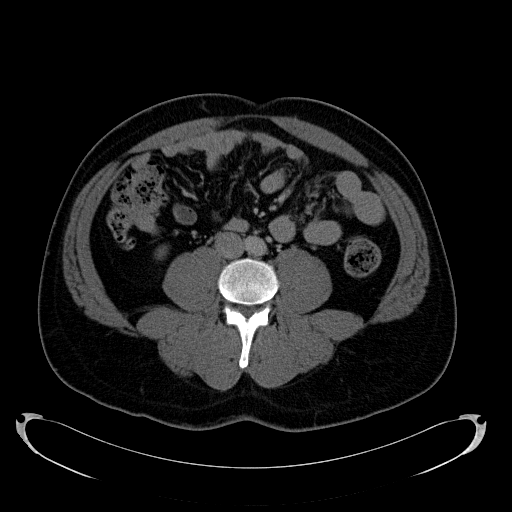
Axial slice of a contrast-enhanced CT, soft-tissue window (W 450, L 110).
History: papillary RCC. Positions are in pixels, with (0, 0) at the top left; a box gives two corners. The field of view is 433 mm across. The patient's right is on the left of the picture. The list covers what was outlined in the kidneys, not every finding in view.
The picture shows the right kidney, 14 × 10 mm, about 5 HU; box x1=154 y1=245 x2=168 y2=259.